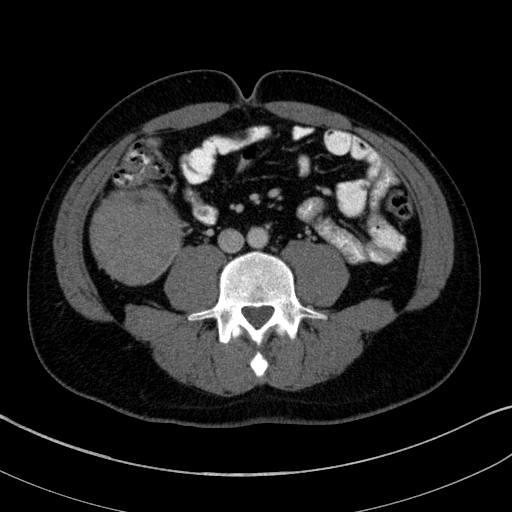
Picture 1: Axial slice of a venous-phase CT, soft-tissue window (W 450, L 110), mean of 3 thin slices.
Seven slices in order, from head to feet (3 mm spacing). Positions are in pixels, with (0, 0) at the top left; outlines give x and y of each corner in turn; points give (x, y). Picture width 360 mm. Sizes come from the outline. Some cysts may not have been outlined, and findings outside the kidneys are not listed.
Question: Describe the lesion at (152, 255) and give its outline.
Answer: Mass in the right kidney, 7.2 × 6.5 cm, mean 75 HU; <outline>153 186 164 195 183 225 180 249 169 266 154 281 127 285 112 278 98 266 90 240 93 214 101 199 113 191</outline>.
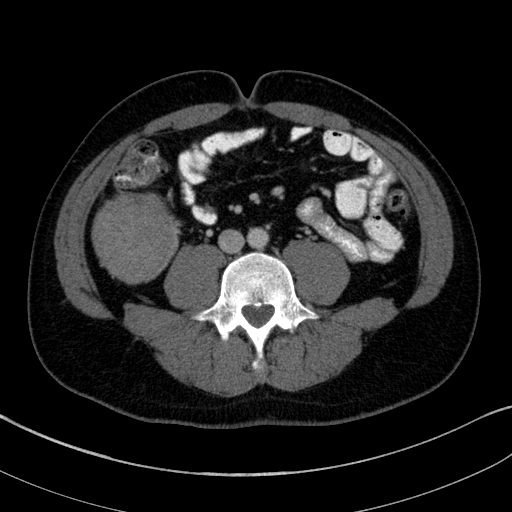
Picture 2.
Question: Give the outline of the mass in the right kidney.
Answer: <outline>154 193 179 222 177 247 166 266 154 278 147 282 128 284 113 277 100 265 92 240 93 222 104 202 117 194</outline>, 6.7 × 6.2 cm, averaging 75 HU.
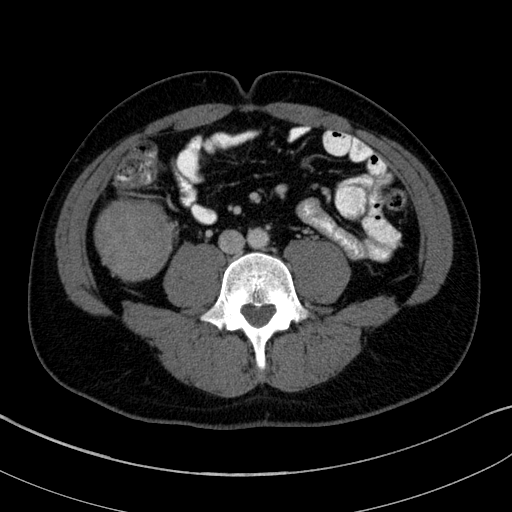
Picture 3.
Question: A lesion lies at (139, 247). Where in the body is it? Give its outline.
Answer: Mass in the right kidney, 6.3 cm in long axis, mean 80 HU; <outline>148 196 162 206 173 225 176 238 163 266 154 276 140 281 124 282 102 263 94 239 95 224 99 213 113 200</outline>.
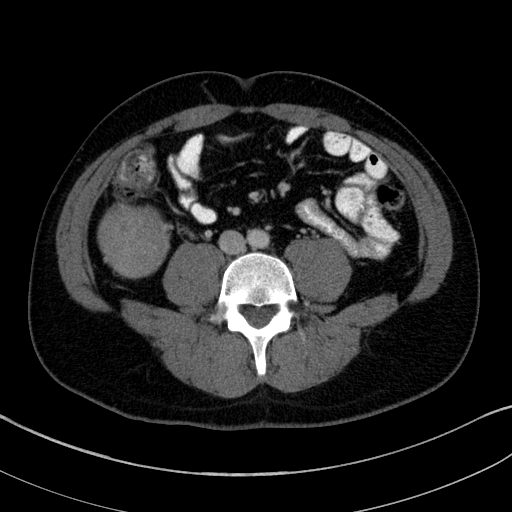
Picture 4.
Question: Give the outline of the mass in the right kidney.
Answer: <outline>113 204 147 205 160 214 169 230 169 248 155 272 137 278 123 277 103 260 97 240 98 226 104 213</outline>, 5.6 cm in long axis, mean 80 HU.
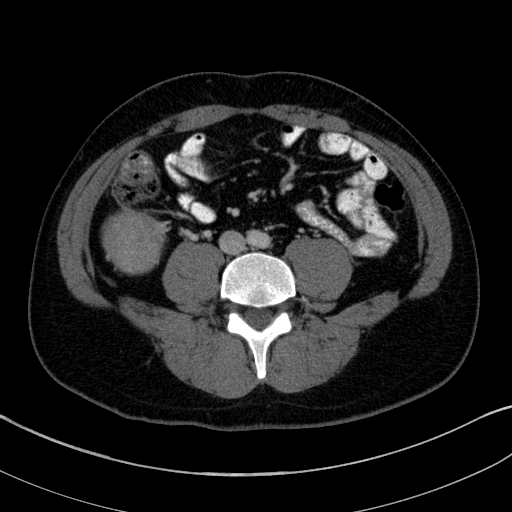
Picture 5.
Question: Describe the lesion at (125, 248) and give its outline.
Answer: Edge of the mass in the right kidney, 4.9 × 4.5 cm; <outline>125 207 145 211 153 216 162 226 165 235 158 263 150 271 140 274 131 275 116 269 113 263 107 259 101 241 101 227 109 215</outline>.
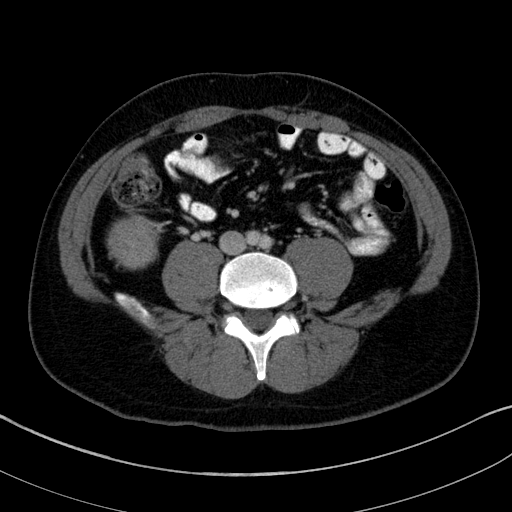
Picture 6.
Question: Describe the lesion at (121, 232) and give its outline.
Answer: Outer part of the mass in the right kidney, 4.1 cm in long axis; <outline>130 212 145 216 154 222 159 231 158 256 144 268 133 270 118 265 115 259 109 258 106 240 112 223</outline>.
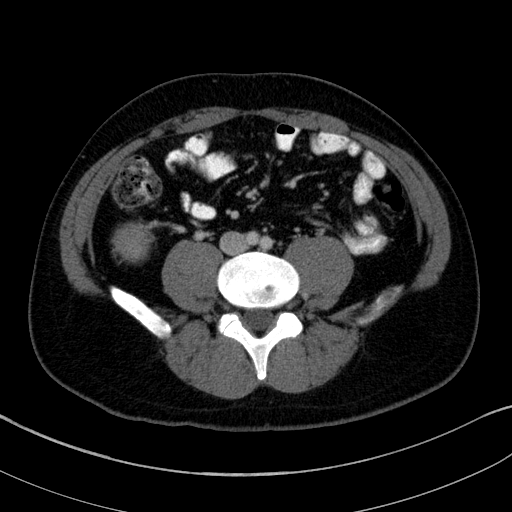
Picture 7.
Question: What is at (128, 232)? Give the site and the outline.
Answer: Edge of the mass in the right kidney, 3.2 cm in long axis; <outline>140 221 147 227 154 238 154 241 149 245 147 257 137 262 131 262 122 259 118 254 113 254 112 251 113 245 111 240 116 228 127 222</outline>.
Pathology of the mass in the right kidney: chromophobe RCC.